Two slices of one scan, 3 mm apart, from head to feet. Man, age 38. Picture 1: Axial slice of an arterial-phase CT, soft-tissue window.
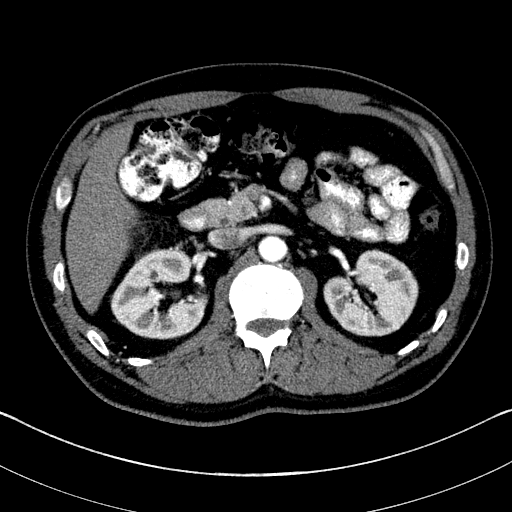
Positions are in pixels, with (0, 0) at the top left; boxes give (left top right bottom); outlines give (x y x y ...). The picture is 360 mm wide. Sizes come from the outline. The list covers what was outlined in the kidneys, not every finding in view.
- Outer part of the tumor in the right kidney: 5 × 2 mm; box (141 226 144 233)
- Right kidney: 68 × 64 mm; outline (174 247 191 259 193 266 189 277 180 283 159 282 156 286 161 291 177 290 180 298 186 298 197 290 201 291 206 299 203 316 192 331 176 337 151 338 135 334 114 317 111 308 111 296 136 259 158 248)
- Left kidney: 66 mm in long axis; outline (373 250 393 256 411 270 416 280 417 297 410 315 398 329 383 335 360 335 344 329 332 315 324 298 324 288 332 278 348 277 351 283 351 299 375 313 378 294 369 286 359 283 352 272 359 255)
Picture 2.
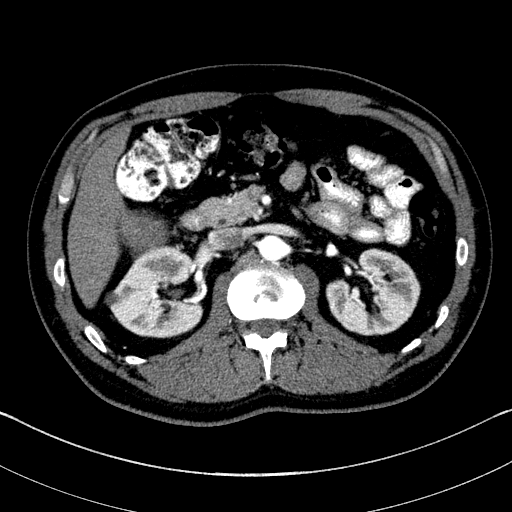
- Outer part of the tumor in the right kidney: 37 mm in long axis; outline (134 210 145 210 163 219 171 233 165 245 141 254 133 254 120 236 120 221)
- Right kidney: 69 × 64 mm; outline (174 246 192 258 194 274 185 282 170 285 168 289 180 289 181 299 195 294 202 307 202 315 191 330 177 335 153 337 135 334 113 315 110 306 116 304 120 297 112 291 134 258 157 248)
- Left kidney: outline (374 248 396 255 411 267 418 282 419 293 411 315 396 329 383 334 367 335 347 329 333 316 327 300 326 289 330 283 342 279 348 285 353 298 363 303 367 311 378 310 378 291 370 279 362 273 359 265 360 255)